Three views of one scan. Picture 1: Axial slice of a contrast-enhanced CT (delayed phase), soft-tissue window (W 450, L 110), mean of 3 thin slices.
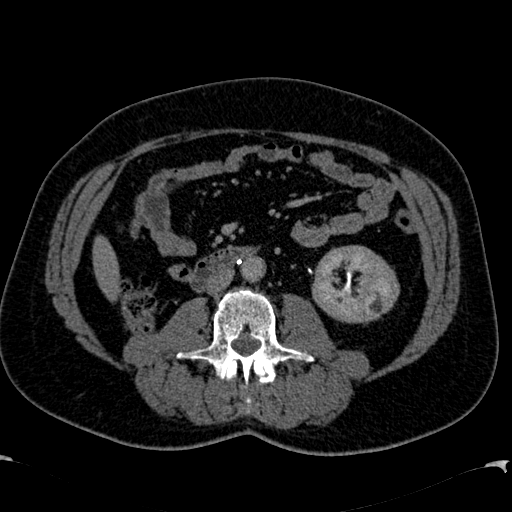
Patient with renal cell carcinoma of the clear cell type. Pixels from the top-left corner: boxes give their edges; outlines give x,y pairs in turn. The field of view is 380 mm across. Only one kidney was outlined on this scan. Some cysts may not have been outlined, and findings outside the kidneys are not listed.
FINDINGS:
1. The left kidney is seen (66 × 58 mm, mean 110 HU); outline (350,245,366,247,393,269,399,292,389,311,366,323,347,322,333,318,317,306,311,291,314,270,321,257,333,248).
2. A left renal mass is seen (12 × 10 mm, mean 5 HU); outline (378,297,382,302,382,309,380,312,376,312,369,309,369,305).
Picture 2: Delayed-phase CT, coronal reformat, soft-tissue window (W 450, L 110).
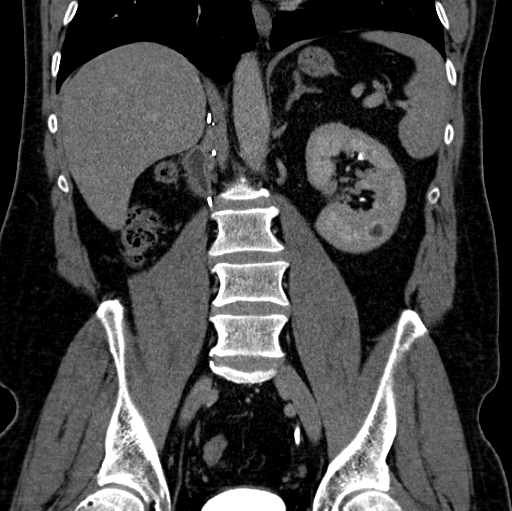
FINDINGS:
1. The picture shows the left kidney (part 1 of 3), 5 × 4 mm; box (left=346, top=165, right=350, bottom=171).
2. Left kidney (part 2 of 3): 101 mm in long axis, averaging 100 HU; outline (331,122,360,129,383,144,400,168,405,201,395,230,381,245,368,251,356,253,336,248,315,228,319,213,327,201,307,179,305,151,312,130,319,125).
3. The picture shows the left kidney (part 3 of 3), 6 × 4 mm; box (left=359, top=197, right=366, bottom=202).
4. A left renal mass is seen (13 × 10 mm, about 0 HU); outline (376,223,382,224,383,230,381,236,375,237,369,235,369,230).
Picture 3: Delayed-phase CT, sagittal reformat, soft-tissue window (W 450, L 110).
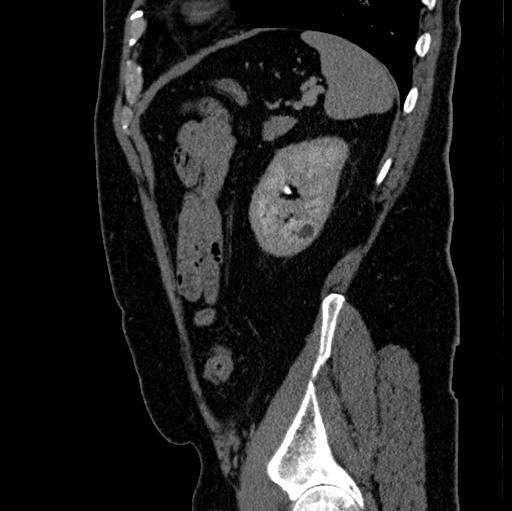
FINDINGS:
1. The picture shows the left kidney, 102 × 58 mm, about 105 HU; outline (320,137,337,137,346,141,348,156,329,214,318,234,305,248,291,256,276,256,262,250,252,228,249,209,254,190,276,150,291,143).
2. A left renal mass is seen (14 × 11 mm, mean 5 HU); outline (302,224,312,224,313,231,311,237,298,237,297,233).
Whole left renal mass: 12 × 10 mm across and 11 mm from top to bottom; volume about 0.7 mL.